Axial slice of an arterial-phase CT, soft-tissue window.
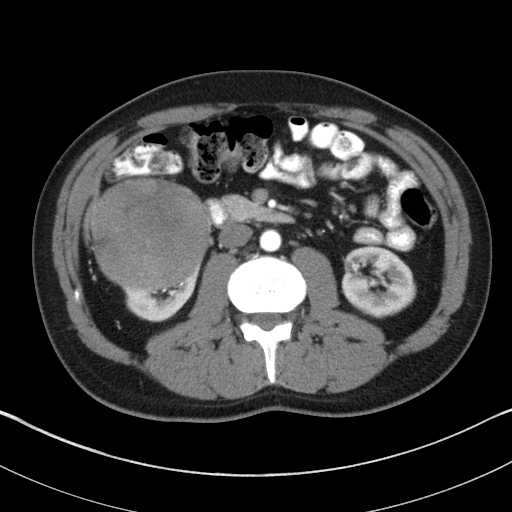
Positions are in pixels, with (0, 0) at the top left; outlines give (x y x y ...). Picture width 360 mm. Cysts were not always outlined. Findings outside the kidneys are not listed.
- Mass in the right kidney: 91 × 81 mm; outline (161 178 189 188 206 206 210 221 211 243 199 267 180 284 150 291 123 288 102 273 96 259 91 226 86 219 93 199 115 184 129 179)
- Right kidney: outline (198 269 189 299 171 317 150 321 136 316 127 307 123 289 150 292 173 288)
- Left kidney: 56 × 46 mm; outline (380 247 397 255 412 274 415 293 412 302 395 313 380 317 364 313 353 306 344 295 341 283 344 260 356 248)
Tissue diagnosis of the mass in the right kidney: chromophobe renal cell carcinoma.